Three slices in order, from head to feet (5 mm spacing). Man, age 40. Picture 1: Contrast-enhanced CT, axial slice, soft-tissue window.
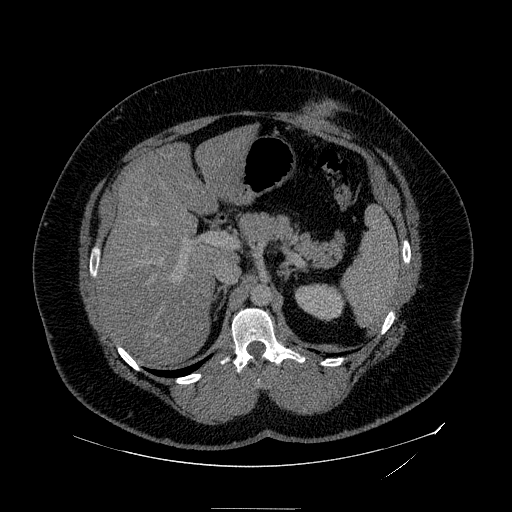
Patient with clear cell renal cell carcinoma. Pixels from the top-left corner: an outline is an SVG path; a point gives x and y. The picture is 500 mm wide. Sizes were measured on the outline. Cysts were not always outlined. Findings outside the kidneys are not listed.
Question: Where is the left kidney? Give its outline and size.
Answer: Outline M310 284H327L336 287L345 302L339 316L327 321L318 319L298 305L294 296L295 290L300 286Z, 51 × 36 mm.
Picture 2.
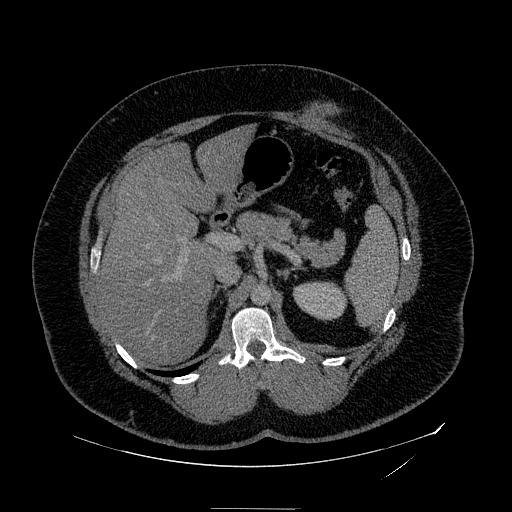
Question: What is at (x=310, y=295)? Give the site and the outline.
Answer: Left kidney, 55 × 40 mm; outline M311 281H331L341 287L345 294L347 301L345 309L341 316L335 319H317L304 312L297 305L293 297V287Z.
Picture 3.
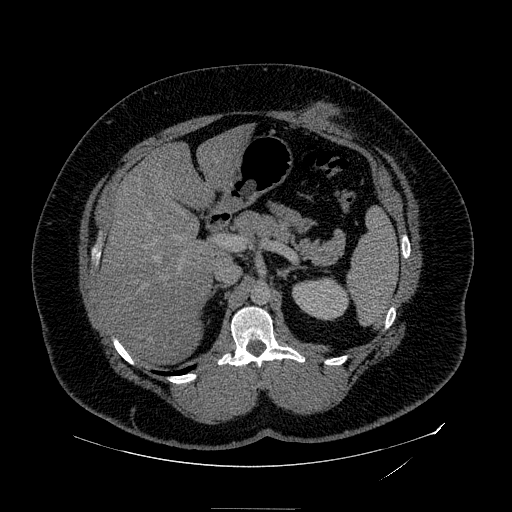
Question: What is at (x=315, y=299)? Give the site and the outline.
Answer: Left kidney, 58 mm in long axis; outline M330 277L345 288L349 302L342 315L335 319H317L297 305L292 296L293 285L304 280Z.